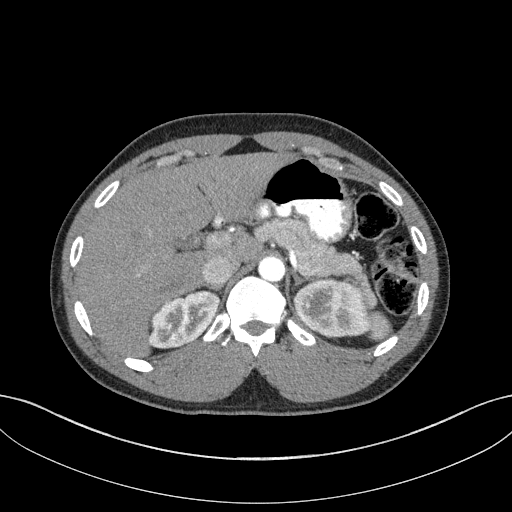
Picture 1: Axial slice of a contrast-enhanced CT (arterial phase), soft-tissue window (W 400, L 40).
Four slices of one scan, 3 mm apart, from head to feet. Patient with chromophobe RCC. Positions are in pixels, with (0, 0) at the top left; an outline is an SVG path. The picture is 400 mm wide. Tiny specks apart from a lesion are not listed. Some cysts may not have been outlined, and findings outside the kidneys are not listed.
FINDINGS:
1. Right kidney: 65 × 37 mm; outline M201 291L218 296L219 301L211 321L195 339L177 347H155L150 344L153 316L164 302Z.
2. Left kidney: 63 × 47 mm; outline M330 278L349 282L361 292L369 314V327L358 335L327 337L301 322L294 303L296 293L306 284L318 279Z.
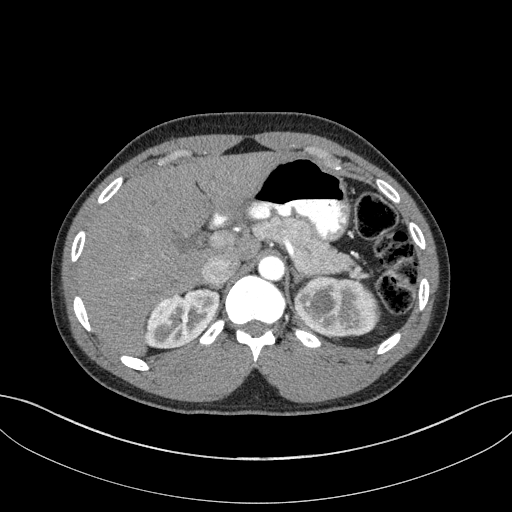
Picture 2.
FINDINGS:
1. The picture shows the right kidney, 68 × 39 mm; outline M199 289L218 293L219 300L214 316L195 338L178 347H153L147 343L145 336L147 322L153 308L160 300L176 295L183 297L190 291Z.
2. Left kidney: 68 mm in long axis; outline M319 276L354 279L372 292L380 313L377 323L366 333L330 337L304 323L296 311L295 297L306 281Z.
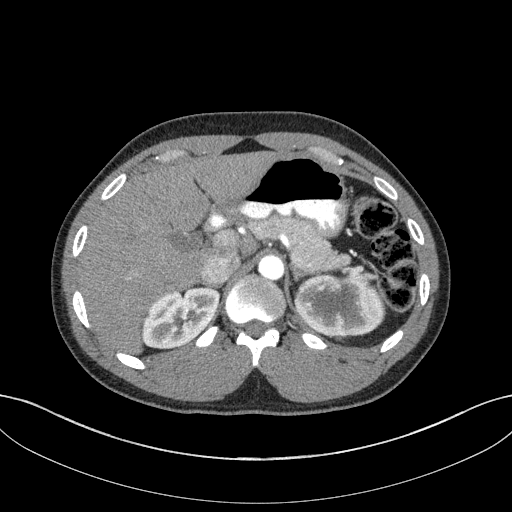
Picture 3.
FINDINGS:
1. Right kidney: 70 × 41 mm; outline M199 287L217 291L219 299L214 314L196 337L177 347L161 348L145 345L142 335L143 324L155 301L166 294L177 292L182 295L189 289Z.
2. The picture shows the left kidney, 72 × 57 mm; outline M359 265L372 274L371 283L384 303L385 313L381 323L369 332L359 335L328 336L305 323L296 308V293L301 282L310 277L329 275L344 278L349 268Z.
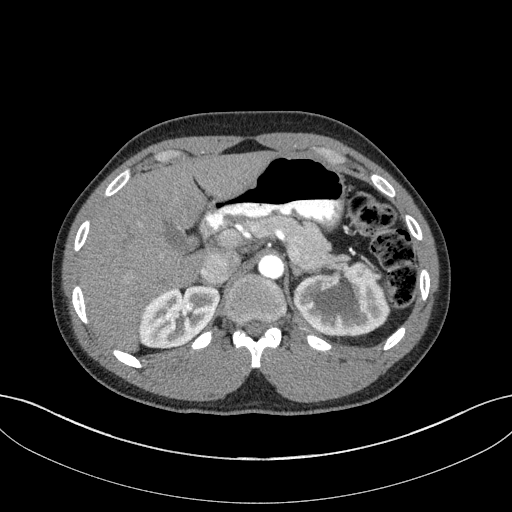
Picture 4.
FINDINGS:
1. The right kidney is seen (73 × 43 mm); outline M193 286L210 287L218 291L219 299L212 318L188 342L174 347H150L140 342L141 316L146 305L161 294L173 289L183 294Z.
2. Left kidney: 77 × 60 mm; outline M359 261L369 264L378 274L377 282L390 308L384 323L363 334L329 335L313 328L301 316L294 302V293L303 278L339 273L341 276L338 284L326 293L324 298L330 305L340 307L353 299L349 282L343 275L344 269Z.